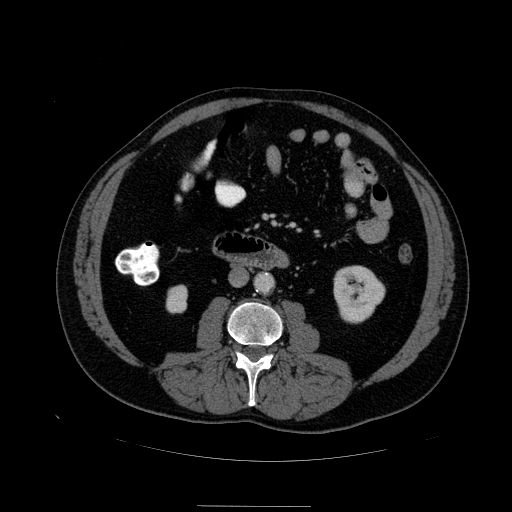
Picture 1: Axial slice of a contrast-enhanced CT, soft-tissue window.
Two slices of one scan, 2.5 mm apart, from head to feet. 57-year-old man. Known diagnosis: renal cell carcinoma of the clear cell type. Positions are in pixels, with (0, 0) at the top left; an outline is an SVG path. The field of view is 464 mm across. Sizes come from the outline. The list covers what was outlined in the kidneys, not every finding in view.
FINDINGS:
1. The right kidney is seen (29 × 21 mm); outline M184 285L187 290L186 308L181 313L171 314L167 311L165 306L166 293L168 288L172 286Z.
2. The left kidney is seen (54 × 50 mm); outline M353 265L367 267L385 285L386 290L383 299L372 314L359 323H349L341 319L333 291L335 273L340 268Z.
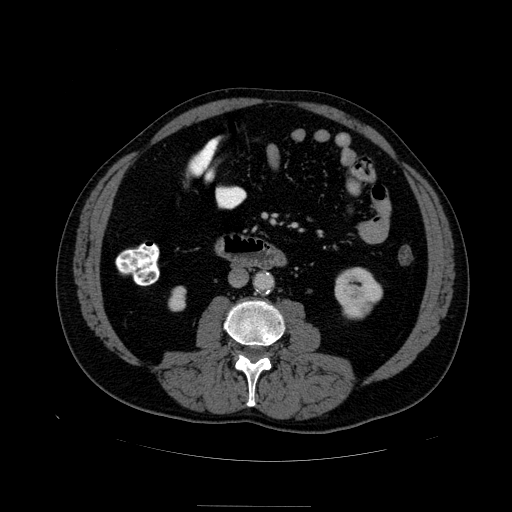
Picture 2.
FINDINGS:
1. The picture shows the right kidney, 26 × 18 mm; outline M176 286H183L186 292L184 309L179 311H171L168 308L167 304V300L170 294L171 290Z.
2. Left kidney: 50 mm in long axis; outline M351 267H362L371 272L381 285L383 292L381 299L374 305L369 314L364 318L356 320L344 318L334 294L336 276L339 272Z.